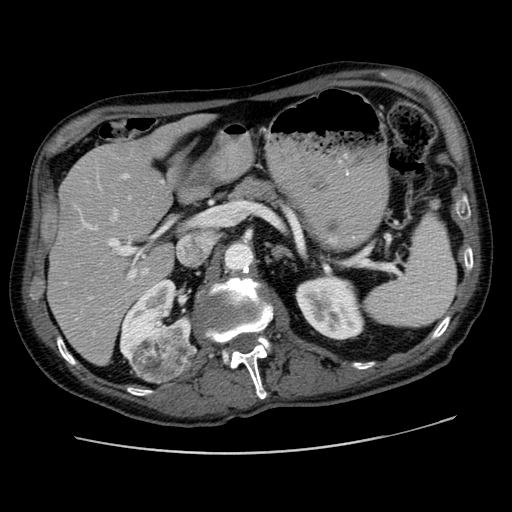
TECHNIQUE: Axial slice of a contrast-enhanced CT, soft-tissue window (W 450, L 110).
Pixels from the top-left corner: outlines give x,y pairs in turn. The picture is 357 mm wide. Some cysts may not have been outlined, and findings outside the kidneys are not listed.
FINDINGS:
1. The right kidney is seen; outline (170,280,175,286,176,295,170,319,173,321,179,316,181,308,184,309,190,328,188,340,174,329,156,327,131,344,128,360,119,349,125,316,146,289,160,281).
2. Mass in the middle part of the right kidney: 48 × 38 mm, about 125 HU; outline (162,327,182,333,195,349,189,369,178,377,159,383,145,381,134,375,129,363,129,352,134,341).
3. The left kidney is seen (54 mm in long axis); outline (334,276,349,281,364,319,363,328,357,336,343,339,323,335,307,322,296,297,298,285,319,277).
IMPRESSION: The mass in the middle part of the right kidney proved to be renal cell carcinoma of the clear cell type.